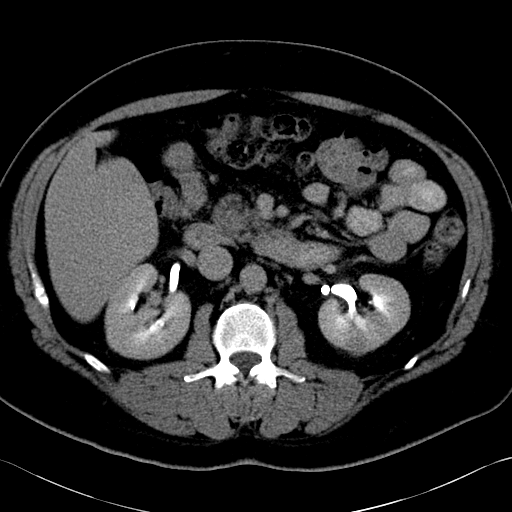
Contrast-enhanced CT (delayed phase), axial slice, soft-tissue window (W 300, L 70).
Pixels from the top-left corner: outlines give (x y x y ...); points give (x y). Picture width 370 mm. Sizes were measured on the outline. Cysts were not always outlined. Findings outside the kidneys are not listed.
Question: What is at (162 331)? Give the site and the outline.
Answer: Right kidney, 70 × 62 mm; outline (146 263 154 266 165 278 162 296 166 294 170 279 177 283 178 289 188 295 191 308 190 320 185 336 171 350 156 358 137 359 122 356 109 347 105 331 105 313 110 296 122 278 136 266).
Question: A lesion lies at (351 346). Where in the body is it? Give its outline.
Answer: Left renal mass, 19 × 17 mm; outline (354 331 360 331 364 333 366 338 367 348 364 354 355 356 350 354 346 350 345 348 345 343 346 338 351 332).
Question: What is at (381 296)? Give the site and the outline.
Answer: Left kidney, 69 mm in long axis; outline (371 273 400 281 408 295 409 317 405 326 385 344 366 352 365 334 354 330 346 339 344 350 334 347 319 327 318 312 326 295 335 287 352 283 358 298 357 304 359 302 365 307 369 296 354 283 361 275).
The left renal mass proved to be papillary RCC.